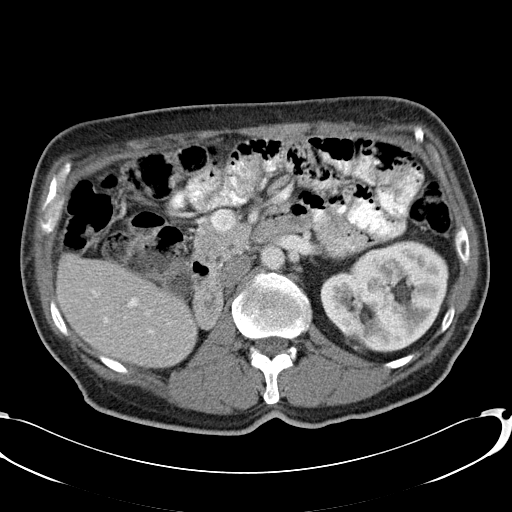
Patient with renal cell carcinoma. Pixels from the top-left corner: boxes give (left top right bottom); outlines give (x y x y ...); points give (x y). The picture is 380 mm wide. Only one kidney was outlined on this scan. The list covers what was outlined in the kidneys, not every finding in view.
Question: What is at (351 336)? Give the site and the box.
Answer: Edge of the region outlined as a mass in the upper pole of the left kidney; box (347 334 357 340).
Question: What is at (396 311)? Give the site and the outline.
Answer: Left kidney, 98 mm in long axis; outline (401 242 418 243 433 250 444 260 447 267 445 295 433 322 408 346 384 352 368 349 358 340 356 334 344 334 327 316 320 298 323 282 331 276 349 271 365 253).
Contrast-enhanced CT (venous phase), axial slice, soft-tissue window (W 350, L 50).